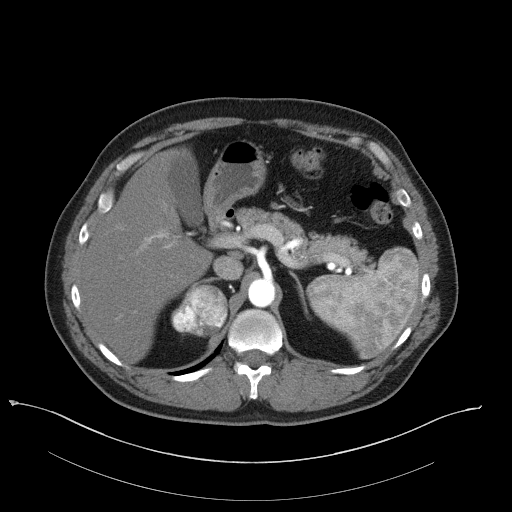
Picture 1: Arterial-phase CT, axial slice, soft-tissue window (W 400, L 50). 459 mm wide.
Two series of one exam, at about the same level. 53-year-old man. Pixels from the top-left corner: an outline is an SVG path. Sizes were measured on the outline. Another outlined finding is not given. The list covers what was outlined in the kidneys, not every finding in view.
Mass in the upper pole of the right kidney: 54 × 47 mm, about 120 HU; outline M193 285H213L222 291L227 301L226 319L214 335L199 336L180 332L172 325V313Z.
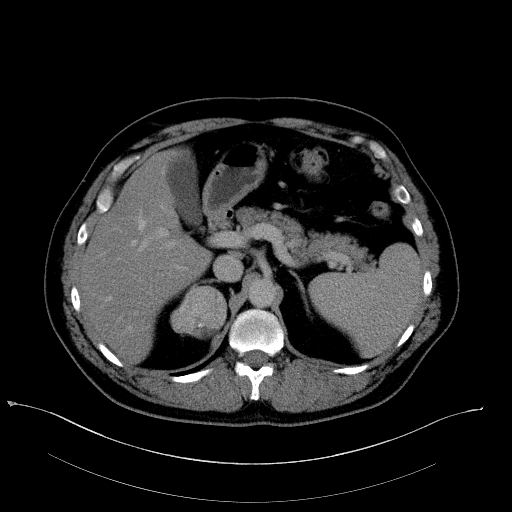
Picture 2: Axial slice of a contrast-enhanced CT, soft-tissue window (W 300, L 70). 456 mm wide.
The picture shows a mass in the upper pole of the right kidney, 54 × 46 mm, about 75 HU; outline M191 286H213L221 291L226 301L225 322L210 338H197L186 333H178L172 326L171 315Z.
The mass in the upper pole of the right kidney measures 120 HU on picture 1 (arterial phase) and 75 HU on picture 2.
Pathology of the mass in the upper pole of the right kidney: clear cell renal cell carcinoma.